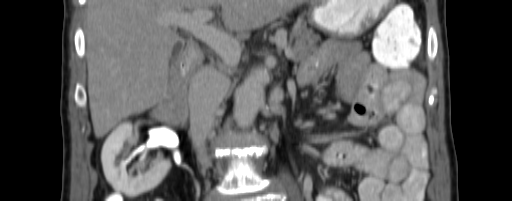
TECHNIQUE: Contrast-enhanced CT, coronal reformat, soft-tissue window.
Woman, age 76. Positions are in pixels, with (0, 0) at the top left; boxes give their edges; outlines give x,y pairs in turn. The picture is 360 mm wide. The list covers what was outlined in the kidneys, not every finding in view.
FINDINGS:
1. The picture shows the right kidney, 56 × 51 mm; outline (123,120,143,120,145,123,140,127,141,140,146,138,148,128,154,128,159,137,164,157,171,160,171,168,157,187,140,196,129,198,113,189,104,178,100,150,104,139).
2. Outer part of the mass in the right kidney: 6 × 4 mm; box (left=154, top=156, right=160, bottom=163).